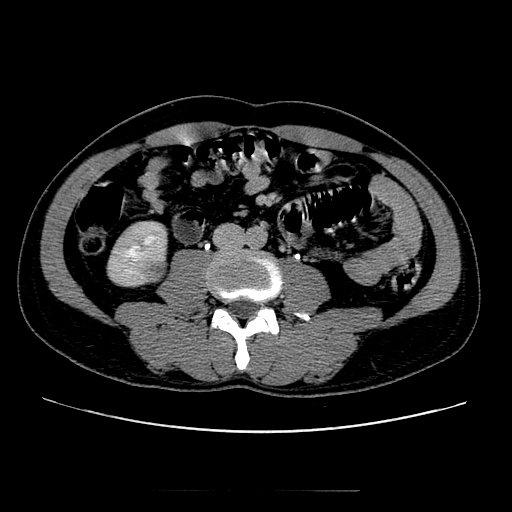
Axial slice of a contrast-enhanced CT (delayed phase), soft-tissue window.
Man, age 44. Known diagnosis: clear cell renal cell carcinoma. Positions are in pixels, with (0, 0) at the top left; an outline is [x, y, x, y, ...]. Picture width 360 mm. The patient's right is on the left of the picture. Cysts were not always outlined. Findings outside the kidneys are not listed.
- Right kidney: 54 mm in long axis; outline [142, 221, 155, 221, 162, 224, 166, 229, 167, 240, 165, 259, 145, 262, 142, 272, 148, 283, 129, 287, 119, 286, 111, 282, 107, 274, 107, 264, 112, 248, 122, 231, 130, 225]
- Outer part of the tumor in the lower pole of the right kidney: 19 × 16 mm; outline [164, 260, 166, 265, 164, 276, 157, 282, 149, 282, 143, 271, 145, 262]